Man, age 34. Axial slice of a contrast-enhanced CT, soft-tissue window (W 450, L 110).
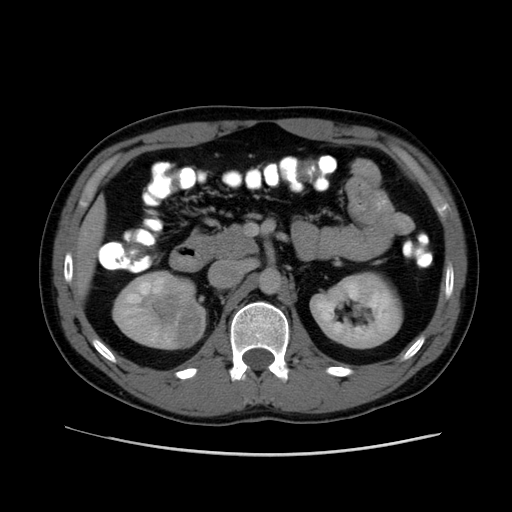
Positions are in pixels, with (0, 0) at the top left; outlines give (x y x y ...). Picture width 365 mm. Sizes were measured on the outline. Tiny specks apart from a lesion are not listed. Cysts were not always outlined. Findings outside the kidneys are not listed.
FINDINGS:
1. The right kidney is seen; outline (168 270 195 285 195 297 204 308 189 298 174 295 166 299 160 313 172 332 173 340 180 348 162 349 140 344 123 335 111 317 111 309 118 292 131 280 145 272).
2. Tumor in the upper pole of the right kidney: 3.8 cm in long axis; outline (173 296 195 302 205 312 205 326 202 336 194 345 183 348 179 347 173 340 172 332 167 327 161 314 166 300).
3. Left kidney: 6.9 cm in long axis; outline (362 271 374 271 389 280 401 301 403 319 396 334 377 346 362 349 332 341 312 317 309 308 310 297 347 276).
IMPRESSION: Pathology of the tumor in the upper pole of the right kidney: clear cell renal cell carcinoma.